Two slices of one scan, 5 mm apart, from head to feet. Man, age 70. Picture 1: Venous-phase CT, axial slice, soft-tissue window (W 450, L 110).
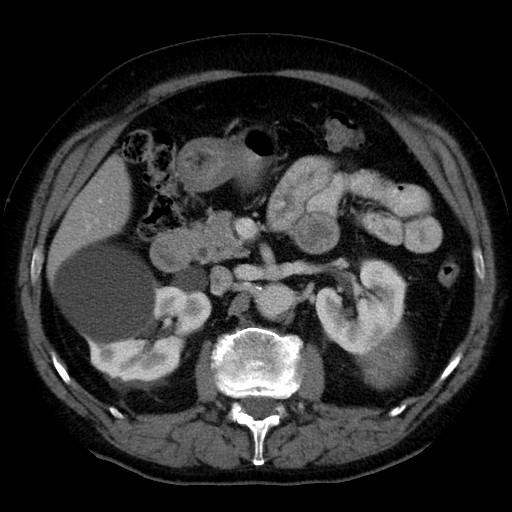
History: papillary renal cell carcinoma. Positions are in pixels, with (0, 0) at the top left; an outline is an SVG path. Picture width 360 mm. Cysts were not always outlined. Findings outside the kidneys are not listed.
[{"finding": "right renal cyst (no. 1)", "details": "7.6 cm in long axis, averaging 10 HU", "outline": "M97 242L111 243L139 256L157 284L153 318L145 330L137 335L106 343L96 342L81 335L63 313L51 288L56 271L66 258L81 248Z"}, {"finding": "right kidney", "outline": "M172 285L187 295L202 291L211 305L210 314L203 326L187 337L179 364L171 373L150 381H124L118 377L111 378L92 366L84 337L106 344L143 332L154 318L158 287Z"}, {"finding": "right renal cyst (no. 2)", "details": "2.5 × 1.9 cm, about 20 HU", "outline": "M190 266H197L204 270L207 278V284L204 290L188 294L183 293L172 284V282L174 276L177 271Z"}, {"finding": "left kidney", "details": "7.0 cm in long axis", "outline": "M363 259H380L391 264L404 279V313L402 321L387 331L380 326L374 327L365 350L354 355L340 347L323 330L316 311L317 293L324 287H335L336 276L343 271L357 275L359 262Z"}, {"finding": "edge of the left renal mass", "details": "5.1 × 3.9 cm", "outline": "M402 321L409 332L414 351L413 372L395 386L375 388L364 381L356 355L367 348L375 327L387 332Z"}]
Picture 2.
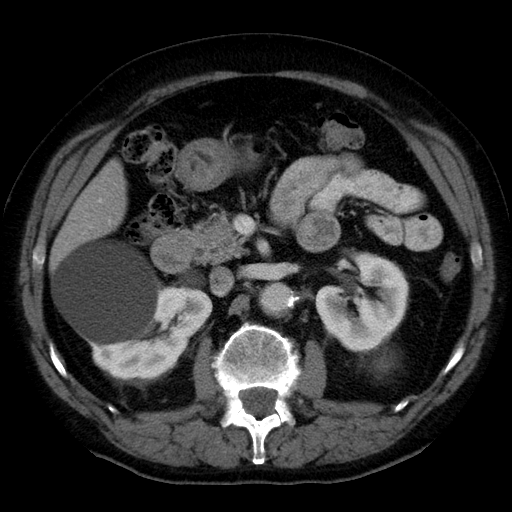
[{"finding": "right renal cyst (no. 1)", "details": "7.9 cm in long axis, mean 10 HU", "outline": "M100 239L124 242L134 247L148 261L162 287L148 330L138 337L98 345L81 337L54 304L51 291V274L58 263L80 245Z"}, {"finding": "right kidney", "outline": "M162 287L201 289L208 294L212 306L209 317L190 337L176 365L158 377L118 379L94 364L92 349L85 339L105 346L143 335L153 320L159 292Z"}, {"finding": "right renal cyst (no. 2)", "details": "2.0 cm in long axis, averaging 10 HU", "outline": "M187 269H194L203 274L205 284L201 288L194 289L179 286L177 283L178 274Z"}, {"finding": "left kidney", "details": "7.1 cm in long axis", "outline": "M353 252H367L394 261L409 285L405 313L397 330L377 347L366 352H355L342 346L326 332L316 307L318 290L326 285L340 284L335 273Z"}, {"finding": "outer part of the left renal mass", "details": "2.9 cm in long axis", "outline": "M385 339H388V345L396 351L399 365L379 379L375 378L370 370L369 366L371 359L369 353L371 350L378 347Z"}]